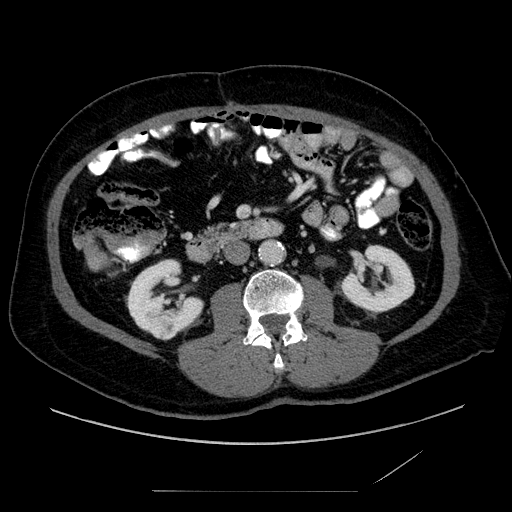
Picture 1: Axial slice of a contrast-enhanced CT, soft-tissue window.
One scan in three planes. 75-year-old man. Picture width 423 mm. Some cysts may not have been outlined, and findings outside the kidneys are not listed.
Tumor in the middle part of the right kidney: 23 × 23 mm. Right kidney. Left kidney: 61 × 55 mm.
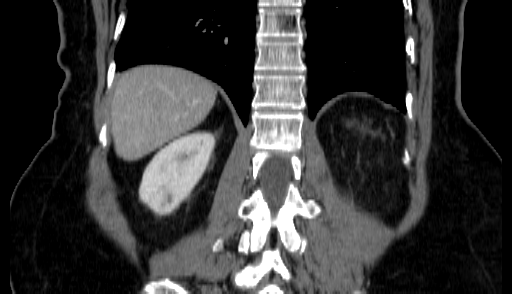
Picture 2: Coronal reformat of a contrast-enhanced CT, soft-tissue window (W 400, L 90).
A tumor in the middle part of the right kidney is seen (23 mm in long axis). The right kidney is seen.
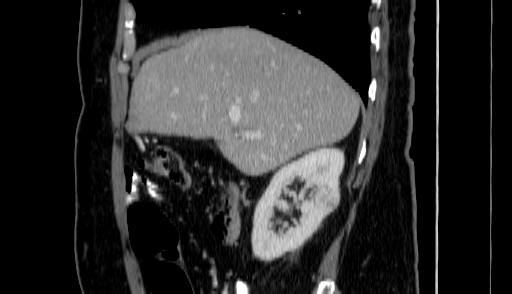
Picture 3: Sagittal reformat of a contrast-enhanced CT, soft-tissue window.
The right kidney is seen. A tumor in the middle part of the right kidney is seen (24 × 21 mm).
Over the whole scan the tumor in the middle part of the right kidney measures 23 × 23 mm across and 20 mm from top to bottom, about 5.6 mL. Pathologic stage pT1a, which fits its size.
Pathology of the tumor in the middle part of the right kidney: clear cell RCC.